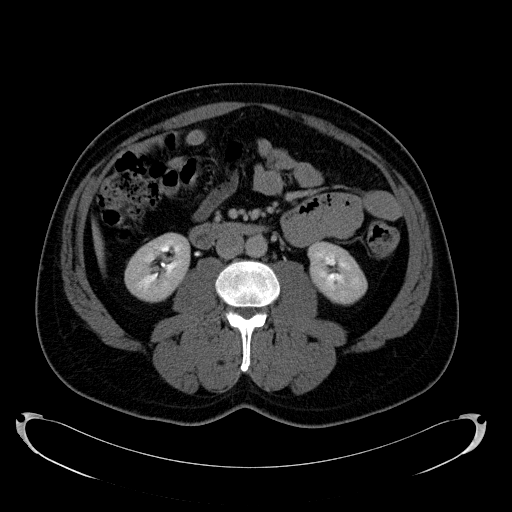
Picture 1: Contrast-enhanced CT, axial slice, soft-tissue window (W 450, L 110).
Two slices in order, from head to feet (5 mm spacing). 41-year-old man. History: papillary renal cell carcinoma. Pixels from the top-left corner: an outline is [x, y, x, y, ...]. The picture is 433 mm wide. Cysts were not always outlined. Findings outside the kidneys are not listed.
- Right kidney: 6.7 × 4.7 cm; outline [166, 232, 183, 235, 190, 245, 190, 262, 176, 290, 164, 300, 154, 302, 140, 300, 130, 293, 124, 282, 124, 272, 130, 257, 138, 247]
- Left kidney: 6.2 × 4.1 cm, averaging 155 HU; outline [318, 241, 327, 241, 343, 247, 354, 257, 363, 271, 367, 283, 364, 294, 358, 301, 348, 305, 335, 303, 318, 292, 309, 273, 310, 261, 307, 251, 310, 245]
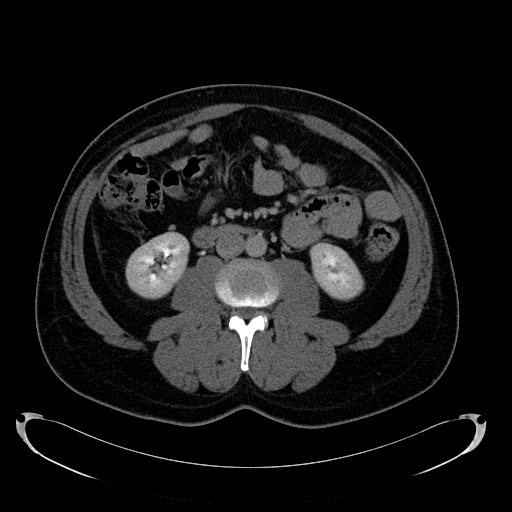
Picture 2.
- Right kidney: 6.5 cm in long axis; outline [164, 232, 182, 234, 189, 242, 188, 261, 184, 274, 172, 290, 156, 299, 146, 299, 132, 292, 125, 278, 125, 268, 135, 248]
- Left kidney: 5.9 × 3.8 cm, averaging 155 HU; outline [322, 241, 343, 248, 364, 279, 363, 292, 348, 301, 328, 296, 312, 275, 310, 246]